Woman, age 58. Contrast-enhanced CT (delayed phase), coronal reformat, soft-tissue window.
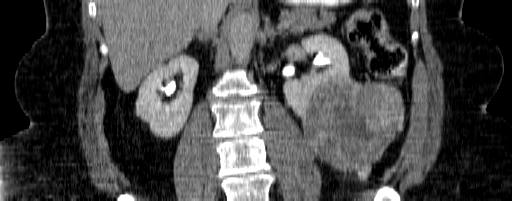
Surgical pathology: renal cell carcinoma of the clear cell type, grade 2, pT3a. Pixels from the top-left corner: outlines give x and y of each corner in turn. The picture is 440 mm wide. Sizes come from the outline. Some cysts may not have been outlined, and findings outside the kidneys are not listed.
The picture shows the right kidney, 7.6 cm in long axis; <outline>184 53 192 56 198 65 191 105 180 131 165 139 156 136 147 123 136 115 135 103 141 82 156 67 167 63 169 59</outline>. Left kidney: <outline>323 32 337 38 345 47 350 77 346 78 341 75 329 75 324 78 315 79 307 87 303 104 297 115 285 100 283 85 288 63 287 52 292 44</outline>. A left renal mass is seen (9.7 × 9.2 cm); <outline>341 76 361 84 385 82 400 93 404 109 398 117 399 129 380 159 372 163 369 173 363 180 359 179 354 172 342 171 316 156 306 145 300 115 307 87 315 79</outline>.